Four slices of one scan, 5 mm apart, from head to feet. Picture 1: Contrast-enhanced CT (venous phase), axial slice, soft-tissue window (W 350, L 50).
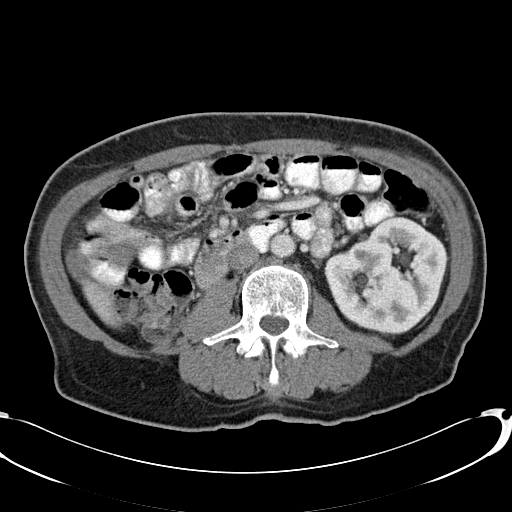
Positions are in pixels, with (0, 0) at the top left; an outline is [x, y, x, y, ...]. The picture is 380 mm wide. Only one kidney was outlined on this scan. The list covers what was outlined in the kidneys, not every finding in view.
The left kidney is seen (92 × 83 mm); outline [399, 217, 416, 223, 435, 235, 445, 250, 446, 263, 438, 295, 433, 306, 409, 328, 398, 332, 387, 332, 363, 326, 350, 319, 341, 311, 331, 292, 325, 268, 330, 257, 345, 253, 355, 244, 364, 241, 381, 222].
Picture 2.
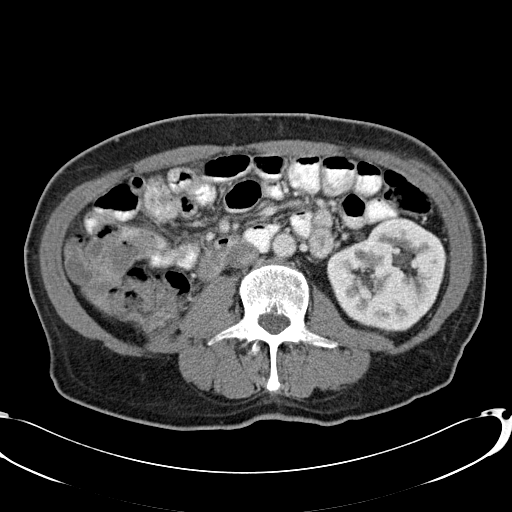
The picture shows the left kidney, 89 mm in long axis; outline [401, 218, 415, 223, 439, 238, 445, 254, 445, 262, 433, 303, 409, 327, 391, 330, 362, 323, 346, 313, 335, 296, 328, 278, 327, 264, 333, 255, 367, 238, 379, 223].
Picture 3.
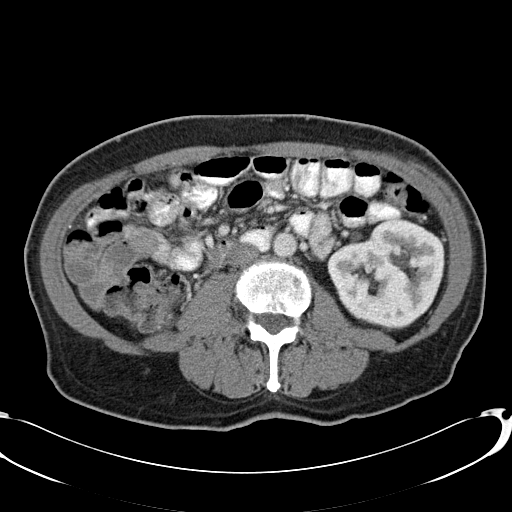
The left kidney is seen (88 × 79 mm); outline [389, 220, 404, 220, 438, 237, 443, 249, 442, 276, 432, 302, 412, 321, 398, 327, 385, 326, 353, 315, 343, 303, 328, 271, 328, 261, 333, 253, 346, 246, 366, 241, 378, 224].
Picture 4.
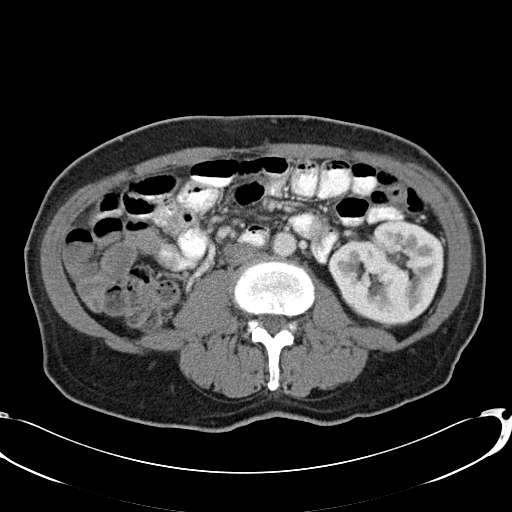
The left kidney is seen (86 mm in long axis); outline [402, 221, 421, 227, 438, 239, 443, 252, 443, 266, 433, 297, 426, 308, 408, 321, 389, 324, 360, 314, 346, 302, 329, 270, 329, 261, 334, 252, 352, 240, 370, 239, 379, 225].